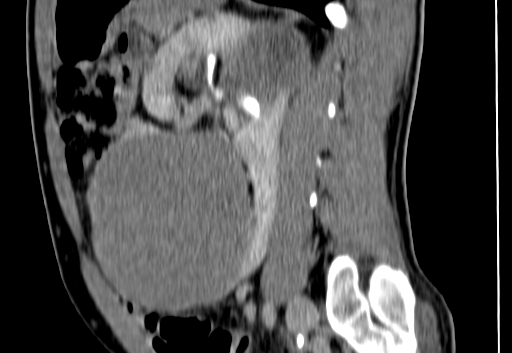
TECHNIQUE: Contrast-enhanced CT (delayed phase), sagittal reformat, soft-tissue window (W 300, L 70).
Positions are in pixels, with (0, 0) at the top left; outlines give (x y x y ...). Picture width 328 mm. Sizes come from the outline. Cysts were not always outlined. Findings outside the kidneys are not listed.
FINDINGS:
1. Left renal mass (part 1 of 4): 13 mm in long axis; outline (153 56 155 65 152 70 144 74 145 67).
2. The picture shows a left renal mass (part 2 of 4), 125 × 112 mm, about 55 HU; outline (130 129 213 131 232 141 251 174 247 192 258 217 253 269 224 300 214 305 201 306 185 315 144 311 131 301 123 300 97 262 91 240 91 217 85 200 89 178 103 150).
3. Left renal mass (part 3 of 4): 27 × 24 mm; outline (188 20 195 32 204 36 206 44 205 50 200 55 185 58 180 57 176 47 165 39 175 32 179 24 186 22).
4. Left renal mass (part 4 of 4): 66 × 52 mm; outline (243 20 270 20 293 25 308 47 310 65 303 79 289 95 276 98 272 103 261 104 254 99 248 98 236 107 227 103 220 88 222 52 232 43).
5. The picture shows the left kidney (part 1 of 2), outline (146 122 150 122 153 124 157 124 163 128 156 131 149 130 148 128 140 126).
6. The picture shows the left kidney (part 2 of 2), outline (219 11 244 19 232 42 222 52 221 62 218 59 214 69 213 81 215 84 218 82 227 103 238 108 247 99 254 99 262 105 272 104 280 98 285 100 278 136 273 218 265 254 255 268 253 257 259 216 254 202 252 174 232 141 221 134 209 130 212 119 208 114 202 115 192 128 172 128 169 123 158 122 144 107 142 97 143 77 155 65 154 54 159 44 164 40 173 44 180 58 200 56 206 50 206 39 195 32 190 20 192 17 206 16).
IMPRESSION: The left renal mass proved to be papillary RCC.